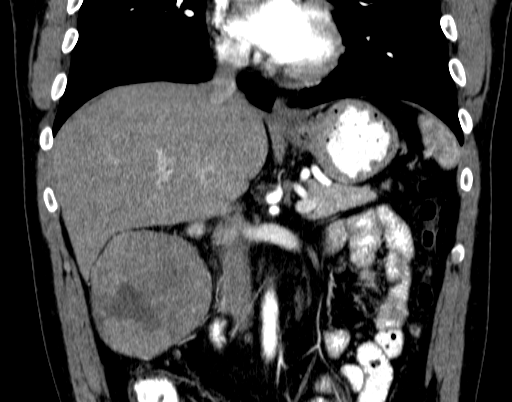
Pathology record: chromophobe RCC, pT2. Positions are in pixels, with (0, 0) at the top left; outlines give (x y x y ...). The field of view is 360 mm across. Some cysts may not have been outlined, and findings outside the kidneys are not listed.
The picture shows a mass in the right kidney, 94 × 87 mm; outline (142 229 179 236 187 240 203 260 211 281 210 301 202 323 181 343 172 345 148 360 114 351 101 339 92 312 90 284 92 268 113 237 119 233).
Contrast-enhanced CT (arterial phase), coronal reformat, soft-tissue window.